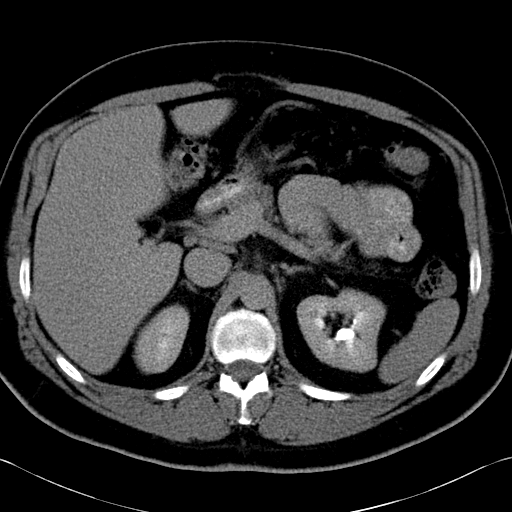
Picture 1: Axial slice of a delayed-phase CT, soft-tissue window (W 300, L 70).
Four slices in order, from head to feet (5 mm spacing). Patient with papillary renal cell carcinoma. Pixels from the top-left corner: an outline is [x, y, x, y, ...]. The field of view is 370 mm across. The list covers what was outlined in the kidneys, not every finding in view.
The picture shows the right kidney, 57 × 34 mm, about 85 HU; outline [174, 304, 185, 306, 189, 314, 189, 323, 179, 355, 163, 372, 143, 373, 133, 356, 138, 331, 164, 307]. Left kidney: 72 × 60 mm; outline [348, 287, 381, 301, 385, 306, 385, 313, 377, 337, 376, 366, 365, 372, 353, 372, 331, 366, 315, 357, 298, 323, 296, 310, 303, 299, 314, 295, 335, 297].
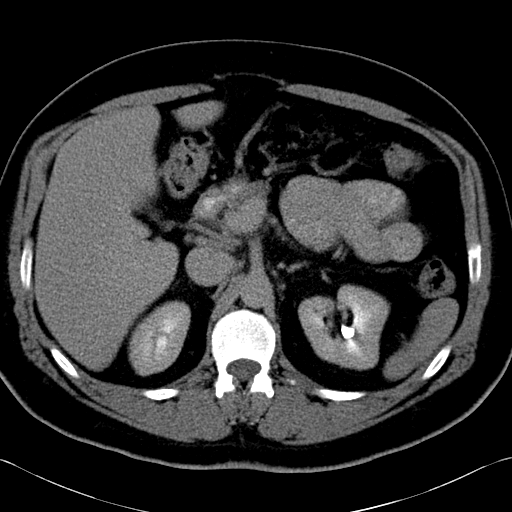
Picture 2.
The picture shows the right kidney, 63 × 38 mm, about 90 HU; outline [167, 301, 186, 302, 190, 310, 190, 323, 179, 355, 163, 371, 144, 376, 136, 374, 129, 360, 129, 339, 136, 323, 146, 313]. The picture shows the left kidney, 71 × 62 mm; outline [344, 284, 362, 286, 383, 297, 389, 304, 389, 311, 379, 338, 376, 364, 364, 369, 345, 367, 315, 354, 299, 320, 299, 303, 314, 296, 334, 299, 339, 286].
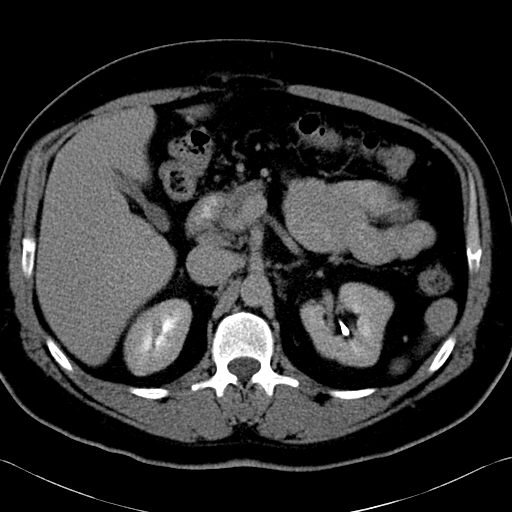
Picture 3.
Right kidney: 66 × 41 mm; outline [178, 298, 186, 300, 191, 307, 192, 317, 179, 354, 159, 371, 143, 376, 132, 374, 123, 358, 123, 342, 136, 314, 145, 308, 167, 299]. Left kidney: 68 mm in long axis; outline [348, 282, 365, 283, 388, 293, 393, 302, 393, 308, 384, 328, 382, 346, 376, 363, 367, 366, 355, 366, 322, 356, 315, 349, 300, 316, 301, 305, 310, 299, 319, 299, 327, 292, 336, 297, 339, 286].
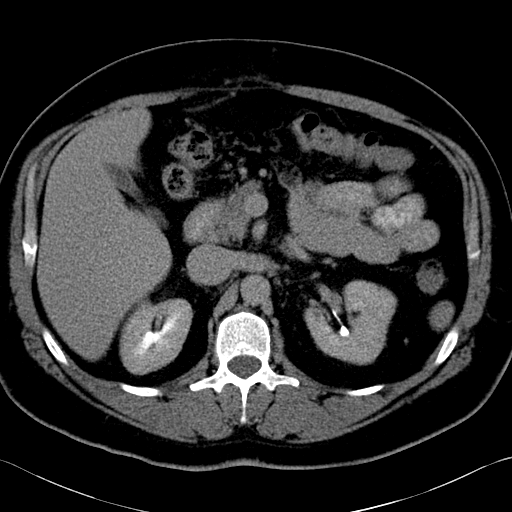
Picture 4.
Right kidney: 67 mm in long axis; outline [169, 298, 186, 299, 193, 313, 180, 353, 156, 371, 137, 375, 128, 371, 119, 355, 119, 338, 122, 325, 130, 313, 145, 300, 155, 303]. The picture shows the left kidney, 69 × 62 mm, mean 80 HU; outline [352, 280, 363, 280, 383, 286, 396, 300, 387, 327, 385, 344, 374, 362, 365, 364, 350, 363, 324, 354, 315, 345, 303, 318, 304, 309, 310, 303, 320, 301, 322, 295, 330, 291, 339, 293, 342, 287].